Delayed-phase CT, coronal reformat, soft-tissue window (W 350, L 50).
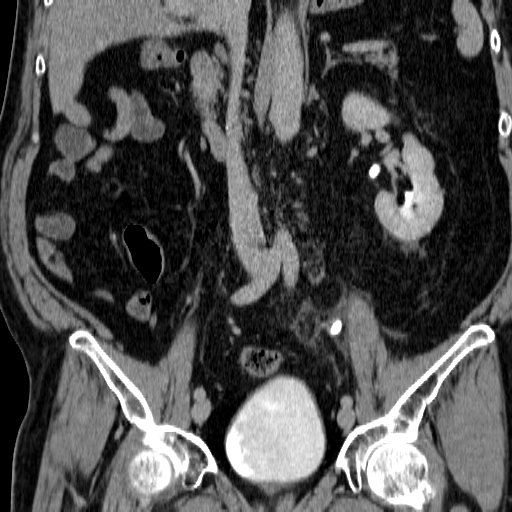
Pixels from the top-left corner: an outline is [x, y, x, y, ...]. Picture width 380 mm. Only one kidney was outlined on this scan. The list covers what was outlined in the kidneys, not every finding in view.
The left kidney (part 1 of 2) is seen; outline [379, 165, 380, 168, 379, 174, 374, 179, 372, 179, 373, 172]. Left kidney (part 2 of 2): about 110 HU; outline [354, 92, 369, 97, 391, 114, 389, 122, 383, 127, 392, 147, 401, 150, 403, 135, 413, 135, 433, 159, 434, 174, 444, 192, 443, 208, 440, 218, 428, 233, 415, 242, 403, 242, 394, 239, 376, 215, 374, 200, 380, 189, 392, 190, 391, 175, 382, 162, 389, 143, 377, 139, 373, 129, 369, 132, 370, 139, 364, 139, 359, 132, 346, 125, 342, 111, 343, 103, 348, 95].